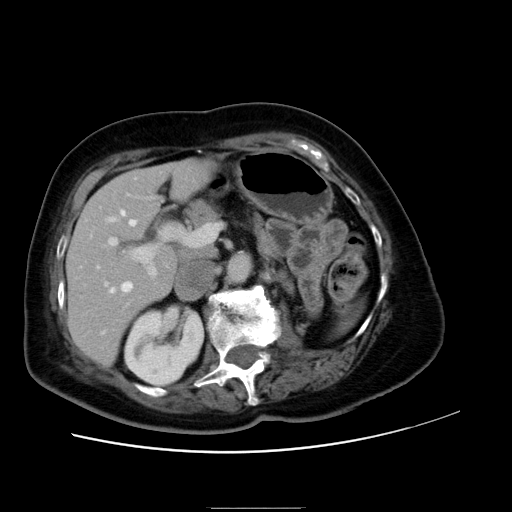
Picture 1: Contrast-enhanced CT (venous phase), axial slice, soft-tissue window (W 400, L 90).
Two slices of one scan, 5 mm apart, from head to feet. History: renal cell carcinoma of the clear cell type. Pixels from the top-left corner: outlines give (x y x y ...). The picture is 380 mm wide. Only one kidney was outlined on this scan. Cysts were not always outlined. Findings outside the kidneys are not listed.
FINDINGS: The picture shows the right kidney, 6.6 cm in long axis; outline (172 304 190 308 198 313 203 329 203 341 196 359 180 378 166 385 151 384 136 377 124 360 124 346 134 320 144 312).
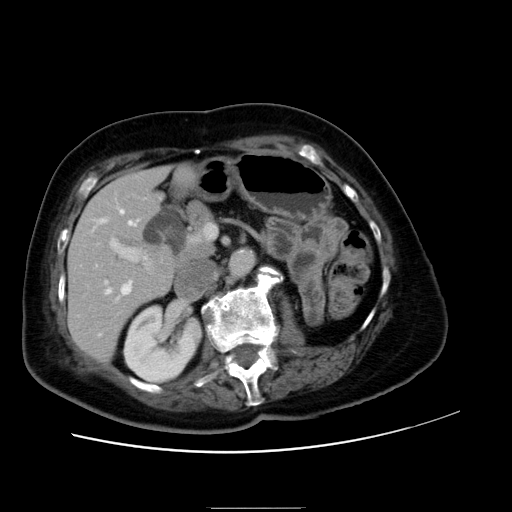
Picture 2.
FINDINGS: The right kidney is seen (6.3 × 5.6 cm); outline (156 304 164 309 168 307 187 317 196 317 201 330 200 341 191 359 177 377 163 382 148 381 136 375 126 365 123 354 127 330 131 321 142 309).